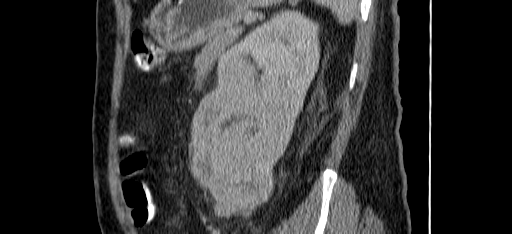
TECHNIQUE: Sagittal reformat of a contrast-enhanced CT, soft-tissue window (W 360, L 60).
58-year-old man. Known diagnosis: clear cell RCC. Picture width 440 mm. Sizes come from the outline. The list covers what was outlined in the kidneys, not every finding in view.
FINDINGS:
1. Left renal cyst or adjoining cysts: 128 × 80 mm.
2. Left kidney.